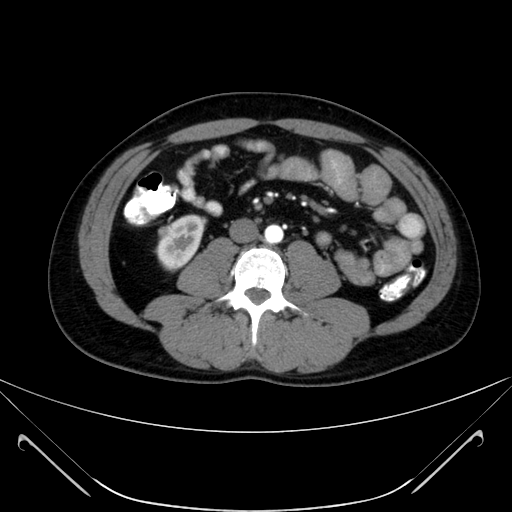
Picture 1: Arterial-phase CT, axial slice, soft-tissue window (W 350, L 50), mean of 3 thin slices.
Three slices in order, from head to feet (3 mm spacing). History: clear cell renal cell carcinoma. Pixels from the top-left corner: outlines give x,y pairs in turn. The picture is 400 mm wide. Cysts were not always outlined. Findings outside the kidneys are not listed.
FINDINGS: The picture shows the right kidney, 50 mm in long axis; outline (192,214,202,217,204,228,197,251,181,268,173,271,165,269,158,260,156,251,159,237,168,234,166,226,185,215).
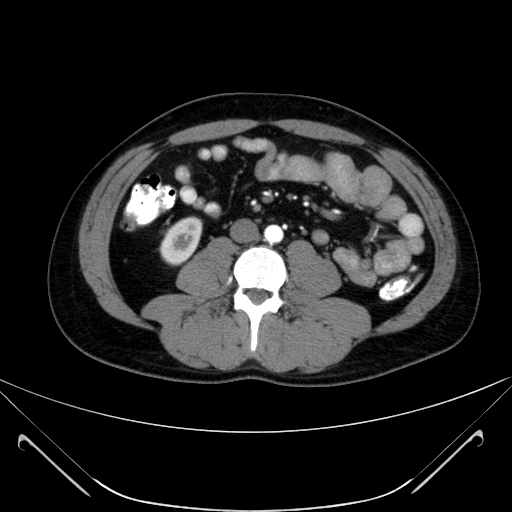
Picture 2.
FINDINGS: The picture shows the right kidney, 43 × 28 mm; outline (188,217,198,218,202,223,202,229,196,250,187,260,178,265,172,265,166,262,160,254,159,248,166,229,181,219).
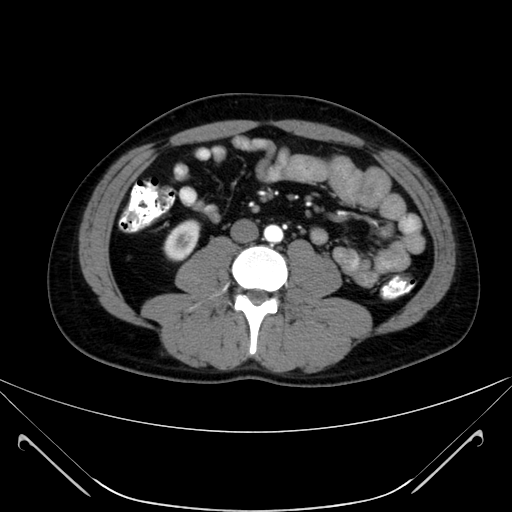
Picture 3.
FINDINGS: The right kidney is seen (36 × 23 mm, mean 120 HU); outline (187,220,197,221,199,225,199,235,193,251,181,260,173,260,168,258,163,248,165,240,171,230).